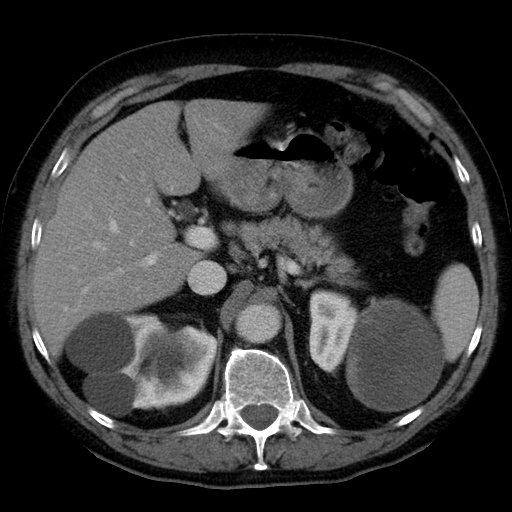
Picture 1: Contrast-enhanced CT (venous phase), axial slice, soft-tissue window (W 450, L 110).
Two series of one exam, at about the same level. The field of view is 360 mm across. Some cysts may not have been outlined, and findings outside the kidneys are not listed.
- Cyst or adjoining cysts in the right kidney (part 1 of 2): 75 × 50 mm, about 15 HU
- Cyst or adjoining cysts in the right kidney (part 2 of 2): 37 × 29 mm
- Right kidney
- Left kidney: 59 × 35 mm, about 180 HU
- Mass in the left kidney: 80 mm in long axis, mean 30 HU
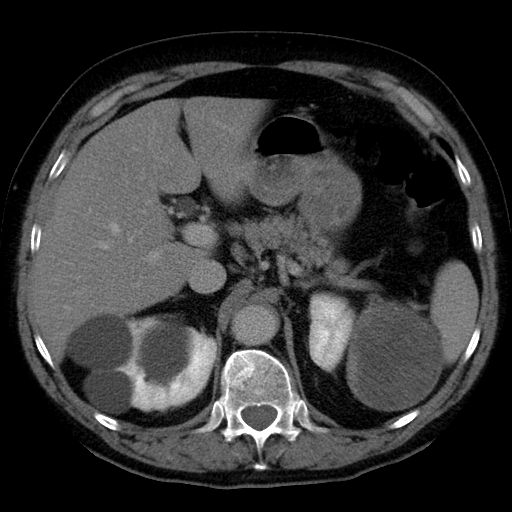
Picture 2: Axial slice of a contrast-enhanced CT (delayed phase), soft-tissue window (W 450, L 110).
- Right kidney
- Left kidney: 58 mm in long axis
- Mass in the left kidney: 79 × 69 mm, mean 30 HU
Mean attenuation of the mass in the left kidney: 30 HU on picture 1 (venous phase) and 30 HU on picture 2 (delayed phase).
The mass in the left kidney proved to be papillary RCC.